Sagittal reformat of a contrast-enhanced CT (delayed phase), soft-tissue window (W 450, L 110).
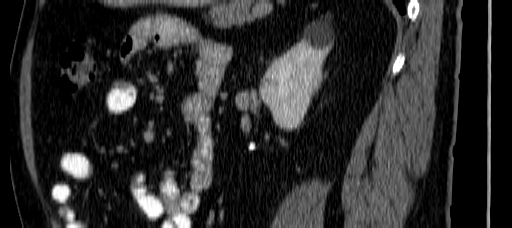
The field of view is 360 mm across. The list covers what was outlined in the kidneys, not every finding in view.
The left kidney is seen (about 160 HU). Left renal cyst: 2.3 × 2.2 cm, about 0 HU.